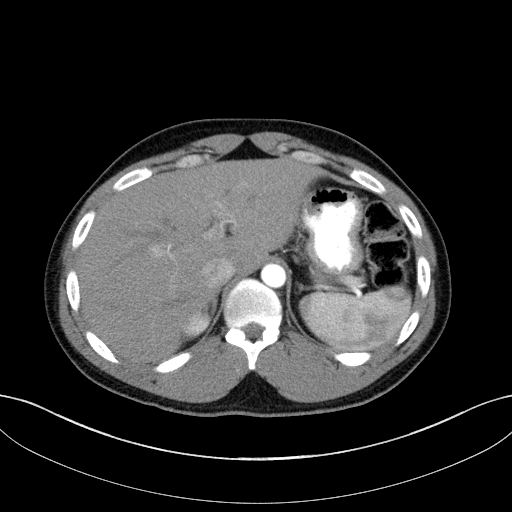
Picture 1: Contrast-enhanced CT (arterial phase), axial slice, soft-tissue window.
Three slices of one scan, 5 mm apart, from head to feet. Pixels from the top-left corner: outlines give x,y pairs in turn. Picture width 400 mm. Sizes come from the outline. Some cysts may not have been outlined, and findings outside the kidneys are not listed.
Right kidney: 22 × 15 mm; outline (199,313,207,314,209,322,204,331,196,336,188,335,186,332,186,326,190,317).
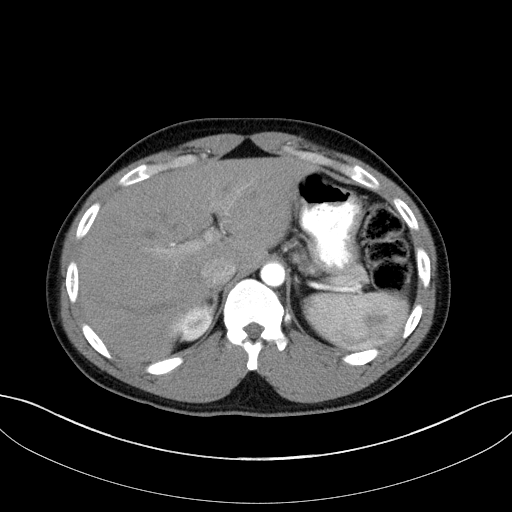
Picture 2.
The picture shows the right kidney, 37 × 23 mm; outline (205,304,212,306,213,313,211,323,201,337,192,341,184,341,173,332,173,324,188,310).
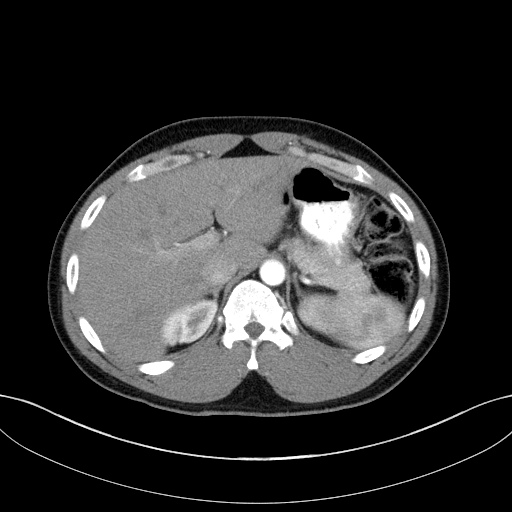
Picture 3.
The picture shows the right kidney, 53 mm in long axis; outline (198,300,216,300,215,315,202,336,189,343,172,346,165,344,161,336,161,326,170,312). The picture shows the left kidney, 32 × 23 mm; outline (317,293,322,295,320,309,325,327,324,331,315,330,305,325,298,315,297,308,303,296,308,294).